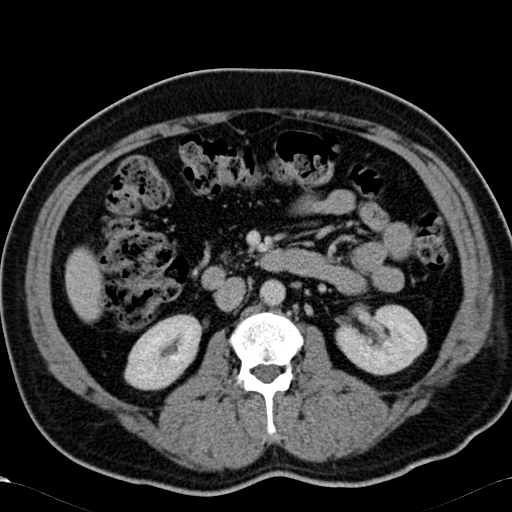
Picture 1: Contrast-enhanced CT, axial slice, soft-tissue window (W 350, L 50).
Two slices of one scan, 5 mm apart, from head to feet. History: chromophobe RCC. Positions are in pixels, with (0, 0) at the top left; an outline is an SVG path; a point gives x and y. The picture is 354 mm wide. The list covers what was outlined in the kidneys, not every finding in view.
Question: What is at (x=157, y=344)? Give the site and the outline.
Answer: Right kidney, 65 mm in long axis, averaging 120 HU; outline M177 315L192 316L200 322L202 330L194 358L174 382L155 389H142L127 382L125 371L128 356L133 344L147 330L159 321Z.
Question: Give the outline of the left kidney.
Answer: Outline M359 304L369 307L372 315L376 308L384 305H399L409 310L418 320L426 335V345L408 367L393 373L374 374L358 367L339 348L335 339L339 324L349 316L351 308Z, 64 × 49 mm.
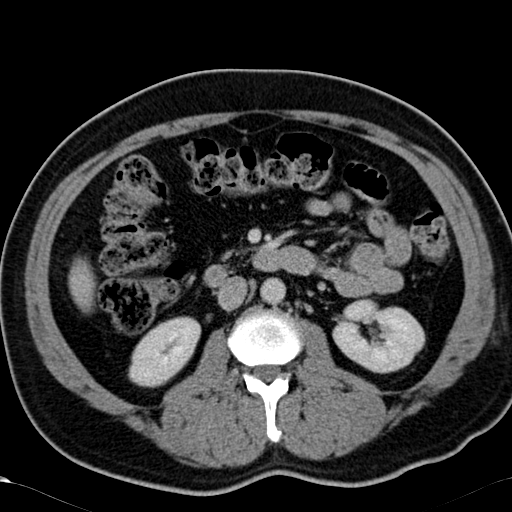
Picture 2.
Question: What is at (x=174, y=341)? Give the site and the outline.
Answer: Right kidney, 62 × 35 mm, mean 125 HU; outline M178 317H190L199 323L201 331L191 357L169 380L156 386H142L129 379L128 371L132 352L147 332L159 323Z.
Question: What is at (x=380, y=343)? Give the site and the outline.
Answer: Left kidney, 65 mm in long axis, mean 115 HU; outline M359 299H369L380 308L394 306L405 309L421 325L425 338L424 344L408 365L395 371L381 373L364 368L343 354L332 335L345 307Z.